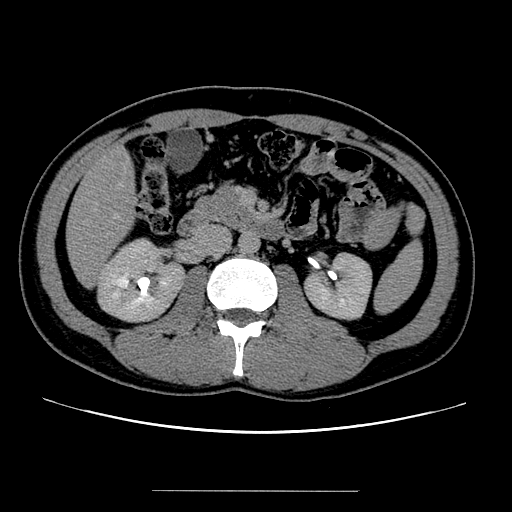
Picture 1: Axial slice of a contrast-enhanced CT (delayed phase), soft-tissue window (W 300, L 70).
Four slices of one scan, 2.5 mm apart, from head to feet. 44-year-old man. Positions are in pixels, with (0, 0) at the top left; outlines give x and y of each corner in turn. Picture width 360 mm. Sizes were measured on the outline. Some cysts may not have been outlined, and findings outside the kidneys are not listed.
- Right kidney: 66 mm in long axis, averaging 125 HU; <outline>146 238 166 248 185 270 185 278 176 298 162 315 148 321 128 322 100 308 97 300 98 277 104 264 119 247 135 239</outline>
- Left kidney: 50 × 48 mm, mean 110 HU; <outline>342 252 363 259 371 270 371 286 363 314 350 320 326 315 312 305 304 290 305 278 311 269 317 268 325 258 332 260</outline>
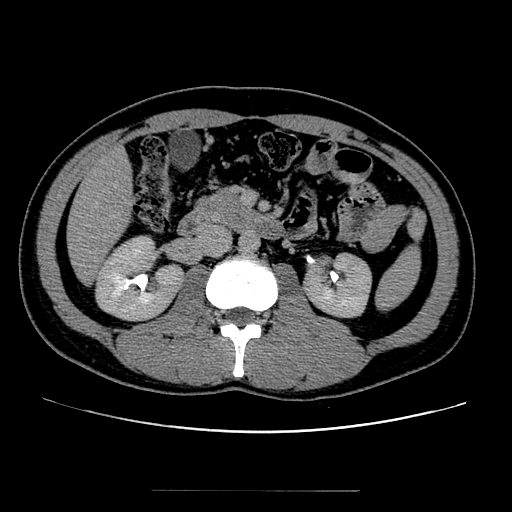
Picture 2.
- Right kidney: 65 × 58 mm; <outline>147 235 171 259 162 255 156 261 156 268 171 262 178 263 183 271 182 284 170 305 157 316 139 321 120 319 98 306 95 298 96 278 102 262 118 244 132 237</outline>
- Left kidney: 52 mm in long axis; <outline>346 252 366 261 371 274 371 285 365 308 359 316 336 317 325 313 309 301 303 289 304 275 308 264 315 263 322 255 333 258</outline>
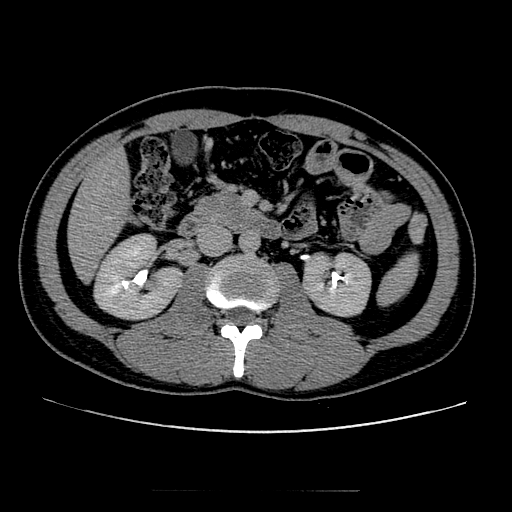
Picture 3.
- Right kidney: 65 mm in long axis, about 130 HU; <outline>149 234 156 237 158 245 169 258 157 259 155 268 175 264 182 272 181 286 171 302 154 316 129 320 111 315 97 306 93 295 101 261 119 242 134 235</outline>
- Left kidney: 54 × 46 mm, about 115 HU; <outline>318 252 333 256 344 252 367 263 371 284 366 305 361 313 349 317 336 316 317 307 308 298 302 281 305 263 311 255</outline>
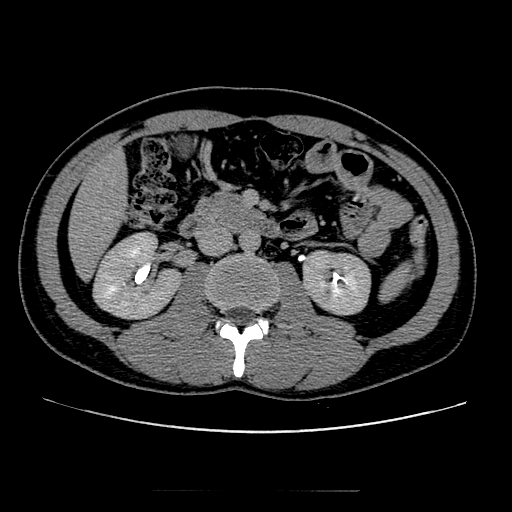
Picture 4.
- Right kidney: 65 mm in long axis, about 130 HU; <outline>148 231 156 235 169 259 160 262 159 268 177 268 181 275 180 284 171 301 154 315 141 319 114 316 99 308 93 298 93 284 100 261 118 241 136 232</outline>
- Left kidney: 54 mm in long axis, about 115 HU; <outline>318 250 348 253 366 263 370 274 370 290 362 310 342 316 330 313 311 300 303 286 303 263 309 253</outline>